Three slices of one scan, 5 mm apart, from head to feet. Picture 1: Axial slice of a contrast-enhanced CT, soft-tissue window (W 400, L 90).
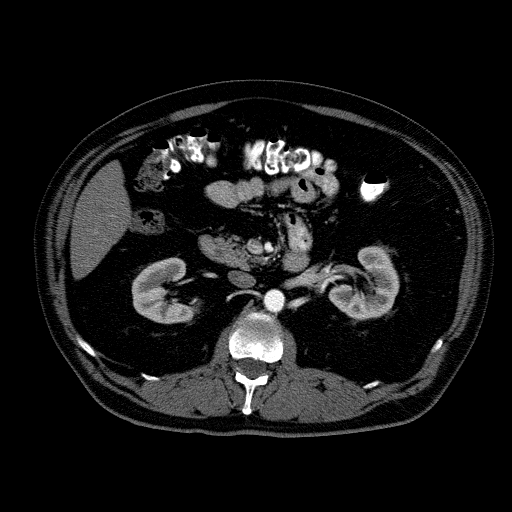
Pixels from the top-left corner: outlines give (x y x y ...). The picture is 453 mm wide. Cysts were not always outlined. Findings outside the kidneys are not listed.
- Right kidney: 64 mm in long axis; outline (176 258 184 262 185 274 178 280 165 280 162 286 167 291 164 298 169 302 175 300 188 305 196 298 199 303 198 312 190 320 168 324 148 319 134 308 132 283 148 265 164 259)
- Left kidney: 69 mm in long axis; outline (372 246 381 247 388 254 397 273 397 294 387 313 368 319 353 319 331 302 329 292 331 287 336 285 346 284 356 287 364 295 369 293 370 281 365 276 357 272 353 278 348 274 348 271 351 269 364 271 363 266 358 257 358 253 362 248)
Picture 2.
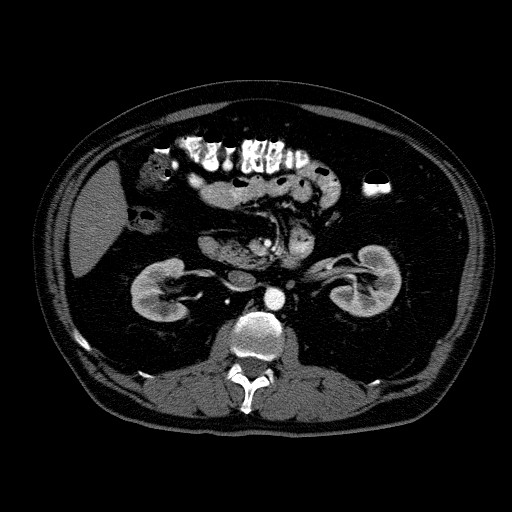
- Right kidney: 61 × 57 mm; outline (171 258 180 259 184 264 184 273 176 278 165 279 160 284 163 292 158 297 166 302 180 299 187 309 186 316 172 321 158 321 137 313 131 301 131 285 137 275 150 264)
- Left kidney: outline (377 245 386 248 394 259 401 284 397 295 385 310 368 316 354 315 332 302 330 293 335 287 352 285 351 279 348 276 352 274 362 287 373 286 375 275 352 270 364 268 360 264 359 249)
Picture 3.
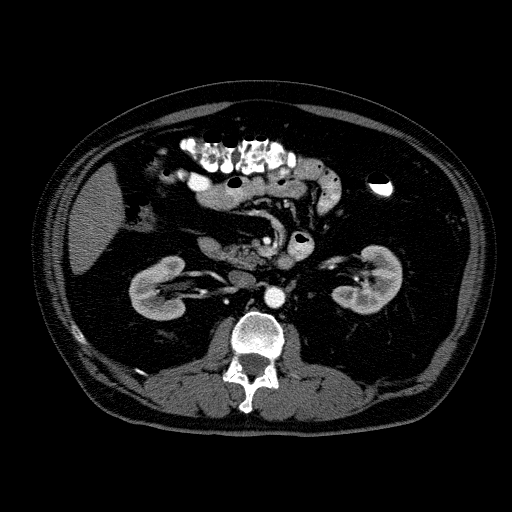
- Right kidney: 62 × 55 mm; outline (177 256 183 260 184 267 180 274 159 284 158 296 165 300 181 296 185 306 184 313 174 319 150 319 138 313 132 306 129 294 132 278 161 259)
- Left kidney: outline (370 245 387 248 401 265 402 280 396 295 374 313 358 313 342 307 331 298 331 293 336 287 359 287 365 278 370 283 374 283 374 276 365 275 361 271 372 269 375 265 370 261 362 261 359 257 360 253)